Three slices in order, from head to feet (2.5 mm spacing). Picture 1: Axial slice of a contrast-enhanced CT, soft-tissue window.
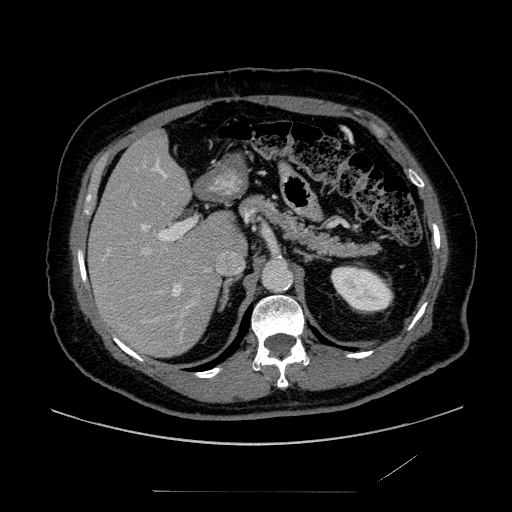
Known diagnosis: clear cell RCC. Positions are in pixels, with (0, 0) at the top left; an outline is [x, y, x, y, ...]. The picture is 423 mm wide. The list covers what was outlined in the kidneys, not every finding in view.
The picture shows the left kidney, 57 × 36 mm; outline [341, 266, 355, 266, 373, 271, 388, 284, 393, 292, 393, 300, 384, 310, 368, 312, 356, 310, 335, 289, 330, 278, 331, 271].
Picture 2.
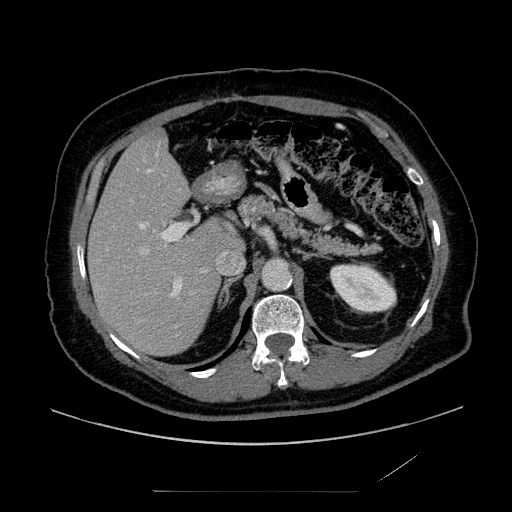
The left kidney is seen (62 × 38 mm); outline [340, 264, 369, 264, 392, 284, 396, 292, 396, 304, 382, 311, 365, 312, 353, 309, 335, 291, 330, 280, 330, 269].
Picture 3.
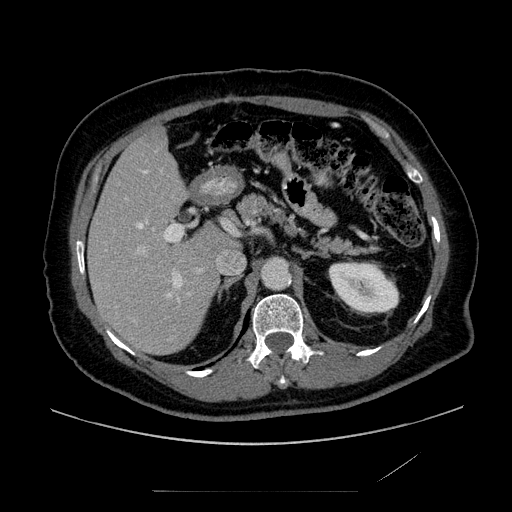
Left kidney: 65 × 42 mm; outline [352, 261, 377, 264, 395, 283, 398, 291, 398, 305, 383, 312, 363, 312, 351, 309, 332, 286, 329, 275, 330, 265].